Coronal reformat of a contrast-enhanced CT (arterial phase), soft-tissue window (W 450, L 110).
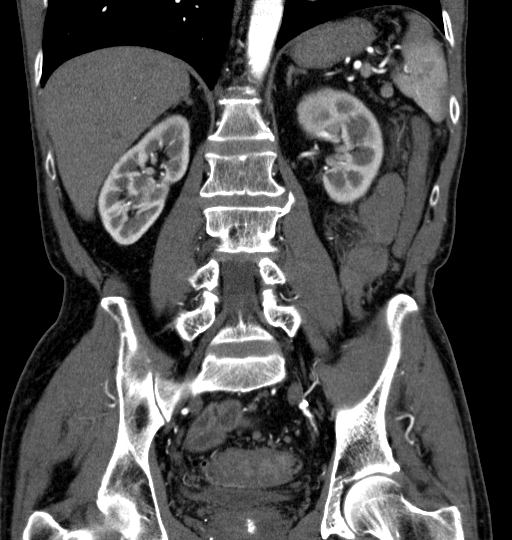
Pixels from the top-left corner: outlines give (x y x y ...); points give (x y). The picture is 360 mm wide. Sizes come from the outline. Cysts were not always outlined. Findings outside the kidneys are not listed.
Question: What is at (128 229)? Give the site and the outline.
Answer: Right kidney; outline (179 115 187 119 189 125 187 167 182 177 171 184 160 213 142 237 132 243 119 244 104 228 98 211 98 197 103 182 119 156 151 127 168 116).
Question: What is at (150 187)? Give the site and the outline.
Answer: Region outlined for the mass in the right kidney; outline (145 179 155 181 159 190 154 198 150 199 148 201 141 201 136 194 135 189 138 183).
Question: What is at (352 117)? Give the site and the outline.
Answer: Left kidney, 8.4 × 5.0 cm; outline (323 88 347 92 356 97 371 111 382 135 383 154 378 173 366 193 350 203 338 203 324 188 322 176 328 157 335 152 332 142 311 137 302 129 296 109 303 96).
The mass in the right kidney proved to be chromophobe RCC.